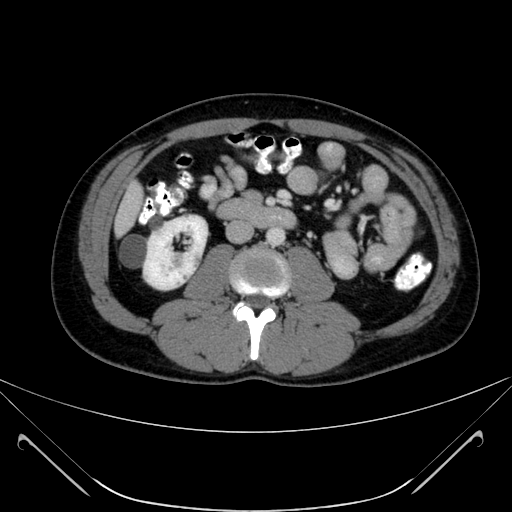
Picture 1: Contrast-enhanced CT (venous phase), axial slice, soft-tissue window (W 360, L 60).
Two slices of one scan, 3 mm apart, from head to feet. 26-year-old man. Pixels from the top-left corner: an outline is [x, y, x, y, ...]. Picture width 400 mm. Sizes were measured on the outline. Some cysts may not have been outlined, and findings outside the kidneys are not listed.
FINDINGS: The picture shows the right kidney, 68 × 47 mm; outline [184, 213, 203, 217, 208, 234, 202, 257, 196, 257, 200, 263, 193, 274, 172, 290, 160, 291, 148, 285, 142, 277, 141, 267, 148, 250, 146, 237, 152, 231, 160, 231, 164, 221].
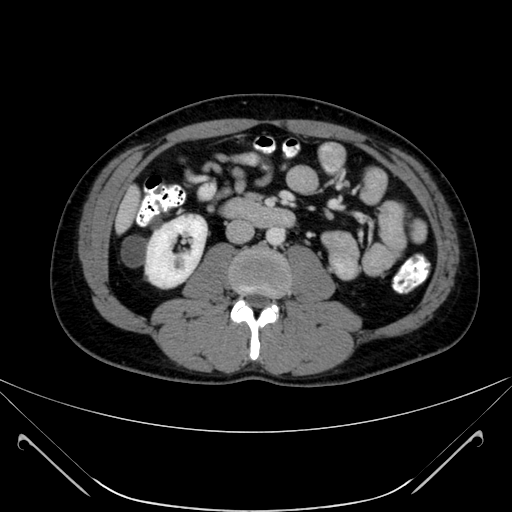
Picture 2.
FINDINGS: Right kidney: 66 × 44 mm; outline [184, 213, 202, 216, 207, 226, 201, 258, 191, 275, 178, 286, 161, 289, 147, 281, 143, 264, 147, 256, 147, 239, 153, 230].